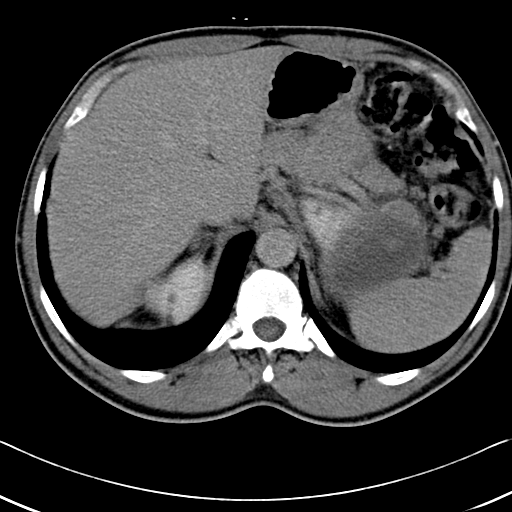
Picture 1: Contrast-enhanced CT (delayed phase), axial slice, soft-tissue window (W 300, L 70).
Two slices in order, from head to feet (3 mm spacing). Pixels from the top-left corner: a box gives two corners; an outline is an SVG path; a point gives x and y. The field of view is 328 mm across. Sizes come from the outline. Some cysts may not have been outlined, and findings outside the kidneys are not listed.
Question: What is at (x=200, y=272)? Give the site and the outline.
Answer: Right kidney, 50 mm in long axis, averaging 100 HU; outline M192 257H200L212 269L210 287L203 302L182 322H161L159 316L147 309L143 303L147 289L178 264Z.
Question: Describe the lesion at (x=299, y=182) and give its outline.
Answer: Outer part of the tumor in the left kidney (part 1 of 2), 25 × 10 mm; outline M295 176L304 180L305 185L314 187L315 189L313 190L310 189L297 191L289 187V193L284 196L277 191L279 188L286 185L289 177Z.
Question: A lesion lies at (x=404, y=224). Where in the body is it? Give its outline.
Answer: Outer part of the tumor in the left kidney (part 2 of 2), 80 × 58 mm; outline M396 198L412 202L423 213L427 224L429 245L423 267L416 273L352 296L343 302L336 299L323 285L320 245L326 238L338 216L346 209L357 205L370 207L377 202Z.
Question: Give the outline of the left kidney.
Answer: Outline M318 192L330 194L331 203L335 205L347 207L335 219L326 238L320 244L305 223L303 213L304 201L315 196Z, averaging 95 HU.
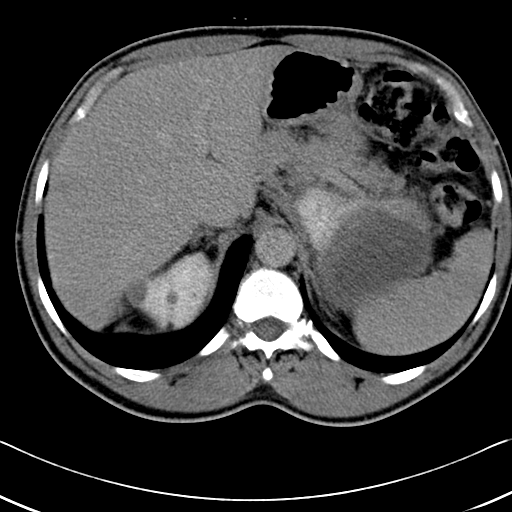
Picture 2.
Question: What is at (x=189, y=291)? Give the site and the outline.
Answer: Right kidney, 58 mm in long axis, mean 115 HU; outline M204 254L217 269L210 297L193 321L185 326L159 329L135 306L144 300L145 281L164 271L186 255Z.
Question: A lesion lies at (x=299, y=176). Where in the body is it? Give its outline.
Answer: Tumor in the left kidney (part 1 of 3), 31 mm in long axis; outline M295 166L307 172L314 179V185L320 189L301 200L296 210L290 205L280 204L272 189L273 186L281 183L284 173Z.
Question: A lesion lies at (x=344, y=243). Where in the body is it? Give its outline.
Answer: Tumor in the left kidney (part 2 of 3), 89 mm in long axis, averaging 35 HU; outline M365 195H409L422 200L432 222L431 260L425 272L394 284L382 294L365 297L350 313L325 299L316 280L315 246L323 239L346 201L362 199Z.
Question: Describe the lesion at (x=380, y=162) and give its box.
Answer: Tumor in the left kidney (part 3 of 3), 5 × 3 mm; box x1=377 y1=158 x2=382 y2=165.
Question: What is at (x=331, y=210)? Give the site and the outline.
Answer: Left kidney, 37 × 27 mm, averaging 110 HU; outline M317 190H326L340 195L345 203L323 239L314 246L302 224L298 207L308 195Z.
The tumor in the left kidney proved to be papillary renal cell carcinoma.